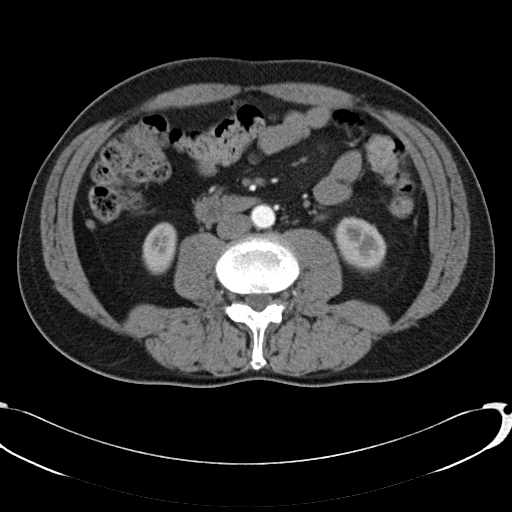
Axial slice of a contrast-enhanced CT (arterial phase), soft-tissue window (W 400, L 50).
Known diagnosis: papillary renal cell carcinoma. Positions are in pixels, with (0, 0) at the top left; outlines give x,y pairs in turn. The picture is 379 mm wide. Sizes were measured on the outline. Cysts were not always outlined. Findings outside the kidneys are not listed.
The right kidney is seen (4.1 cm in long axis, mean 95 HU); outline (166,222,172,224,176,231,175,252,167,271,154,275,147,270,142,258,142,248,150,229,159,223). The left kidney is seen (4.7 cm in long axis, mean 85 HU); outline (356,217,377,228,386,246,383,262,378,270,363,273,343,261,333,232,340,220).